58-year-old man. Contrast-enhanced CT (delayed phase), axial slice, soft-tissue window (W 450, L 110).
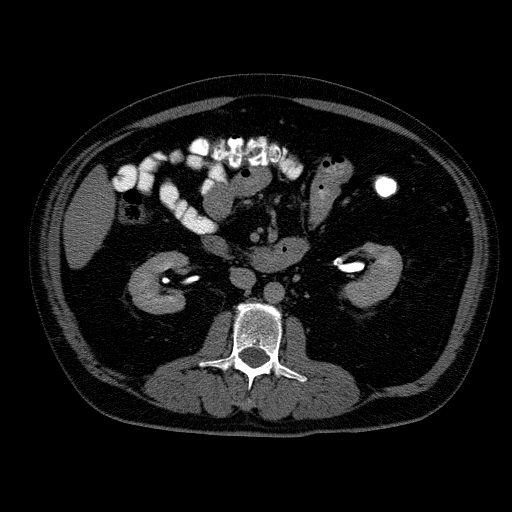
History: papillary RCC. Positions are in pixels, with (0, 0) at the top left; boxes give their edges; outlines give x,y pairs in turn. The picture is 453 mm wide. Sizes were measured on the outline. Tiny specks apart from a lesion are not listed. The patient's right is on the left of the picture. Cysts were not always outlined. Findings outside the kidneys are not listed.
FINDINGS:
1. Right kidney (part 1 of 2): 63 mm in long axis, about 90 HU; outline (174,251,183,254,190,269,186,274,166,269,163,274,169,278,169,283,164,284,159,278,158,282,162,286,183,291,184,308,172,313,150,313,137,308,128,289,133,270,158,253).
2. The picture shows the right kidney (part 2 of 2), box (left=180, top=277, right=188, bottom=284).
3. Left kidney (part 1 of 2): 17 mm in long axis; outline (356,261,363,262,364,267,361,271,347,272,348,264).
4. The left kidney (part 2 of 2) is seen (mean 110 HU); outline (366,242,391,246,399,253,402,268,397,284,391,294,365,308,356,306,347,298,342,297,342,287,362,276,375,260,359,254,361,252,359,248).